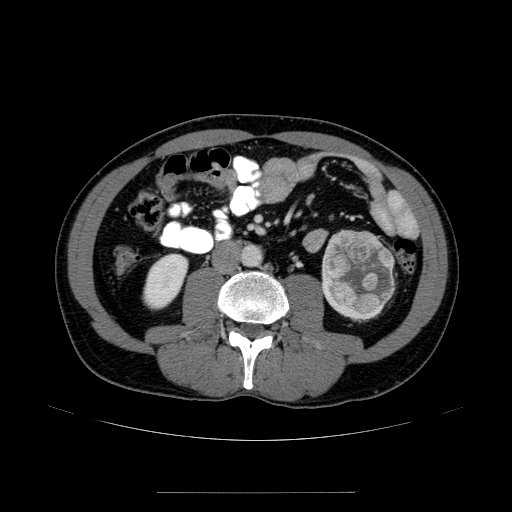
Picture 1: Axial slice of a contrast-enhanced CT, soft-tissue window (W 400, L 90).
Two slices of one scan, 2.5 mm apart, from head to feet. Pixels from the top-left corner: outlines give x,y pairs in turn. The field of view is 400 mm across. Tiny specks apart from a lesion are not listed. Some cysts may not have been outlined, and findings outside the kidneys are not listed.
FINDINGS:
1. The right kidney is seen (50 mm in long axis); outline (170,253,180,253,187,258,188,266,179,293,161,309,153,310,147,308,141,297,149,268,160,257).
2. The picture shows the left kidney, outline (322,279,331,297,340,306,356,314,366,317,377,312,383,307,376,316,370,319,350,319,333,309,325,299,322,286).
3. A mass in the left kidney is seen (71 × 59 mm); outline (342,229,371,232,392,251,395,259,393,274,396,286,393,295,380,310,367,316,340,306,331,296,322,278,322,262,328,240).
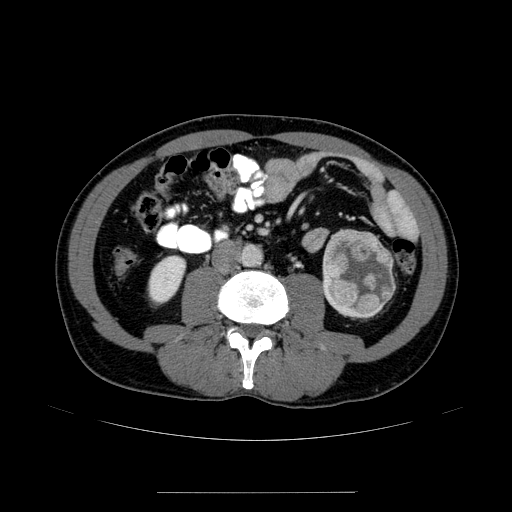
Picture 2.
FINDINGS:
1. The picture shows the right kidney, 44 × 26 mm; outline (169,255,179,255,185,260,186,265,178,290,172,299,162,304,153,305,147,297,146,290,152,269,162,258).
2. The left kidney is seen; outline (325,292,336,306,349,314,368,318,378,312,368,318,345,316,329,305,325,298).
3. The picture shows a mass in the left kidney, 73 × 58 mm; outline (341,228,371,232,393,256,395,292,381,310,369,317,360,317,340,308,325,291,322,268,325,247,330,235).
IMPRESSION: Pathology of the mass in the left kidney: renal cell carcinoma of the clear cell type.